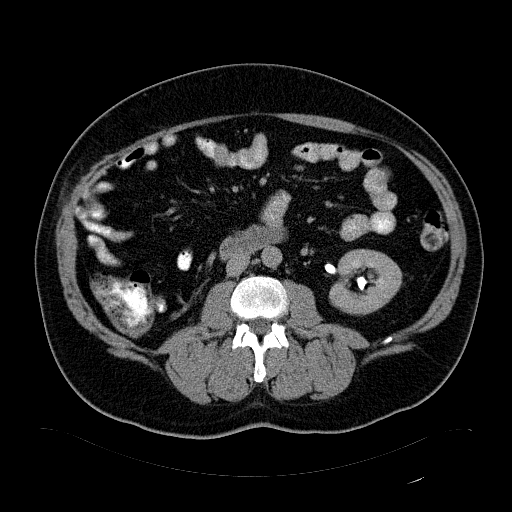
Picture 1: Axial slice of a delayed-phase CT, soft-tissue window.
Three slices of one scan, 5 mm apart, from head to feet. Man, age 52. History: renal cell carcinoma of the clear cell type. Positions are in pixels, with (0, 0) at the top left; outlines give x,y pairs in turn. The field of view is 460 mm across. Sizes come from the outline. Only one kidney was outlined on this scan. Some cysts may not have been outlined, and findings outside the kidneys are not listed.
FINDINGS: Left kidney: 70 mm in long axis; outline (358,249,381,252,391,258,401,272,401,285,390,300,378,309,362,315,340,310,331,305,329,298,331,286,339,278,338,262,347,252).
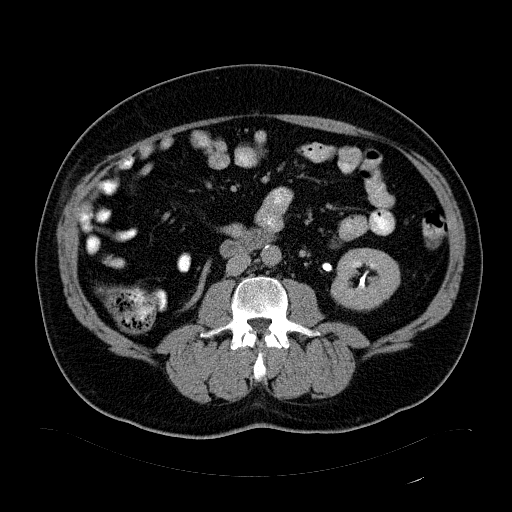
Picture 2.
FINDINGS: Left kidney: 66 × 56 mm; outline (358,248,370,248,385,252,396,262,400,274,399,284,391,295,369,310,348,308,337,303,331,295,331,285,337,275,338,261,347,251).
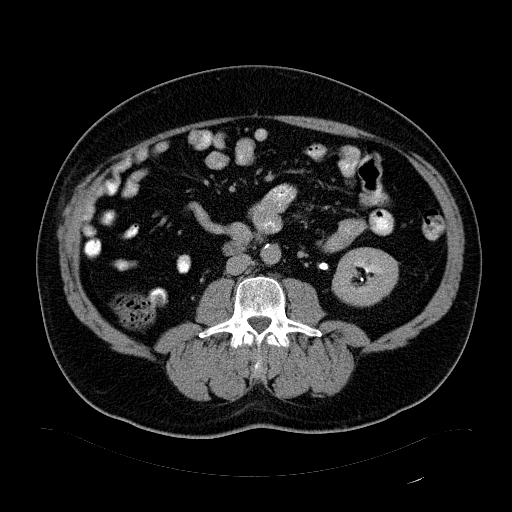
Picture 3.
FINDINGS: The left kidney is seen (65 mm in long axis); outline (361,247,371,247,385,252,397,262,396,283,388,295,371,305,348,304,340,300,331,289,337,265,347,252).